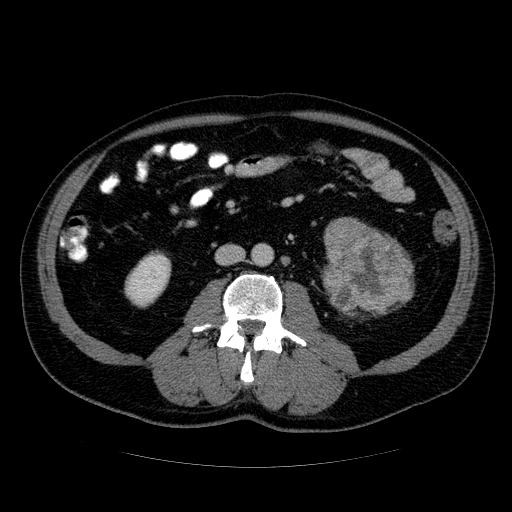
Picture 1: Venous-phase CT, axial slice, soft-tissue window (W 400, L 90).
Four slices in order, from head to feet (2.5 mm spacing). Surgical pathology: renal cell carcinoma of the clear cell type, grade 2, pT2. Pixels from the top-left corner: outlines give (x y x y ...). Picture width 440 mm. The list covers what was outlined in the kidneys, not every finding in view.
The picture shows the right kidney, 53 × 34 mm, about 150 HU; outline (153 251 161 251 170 259 171 265 165 289 154 304 145 308 132 305 124 292 128 273 141 258). The picture shows a mass in the left kidney, 97 × 79 mm, mean 80 HU; outline (342 216 352 216 396 238 407 251 414 264 413 297 404 305 381 315 363 311 359 307 343 312 332 306 325 292 321 276 327 263 323 237 328 223).
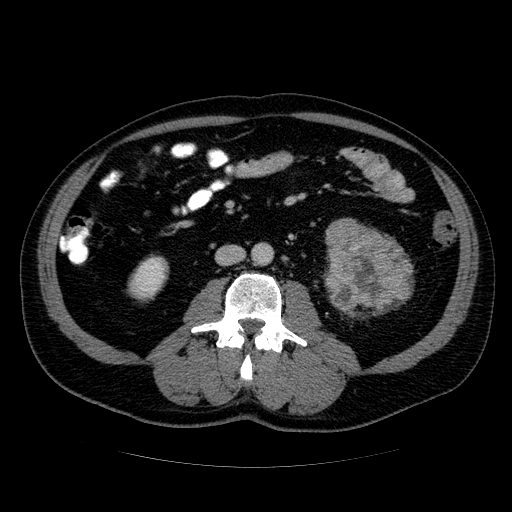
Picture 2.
Right kidney: 44 × 28 mm; outline (153 256 164 258 168 268 167 277 154 298 142 302 129 296 127 283 138 264). The picture shows a mass in the left kidney, 94 × 78 mm, averaging 80 HU; outline (348 217 394 237 413 264 414 283 410 298 396 309 382 313 360 305 345 312 336 309 328 298 324 280 327 263 325 237 330 223).
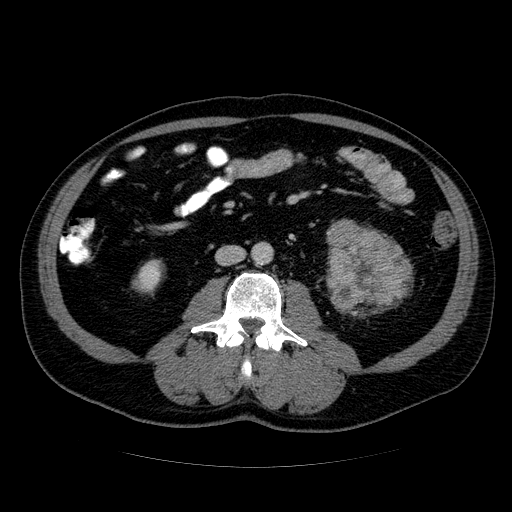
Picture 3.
The right kidney is seen (35 mm in long axis); outline (151 259 160 259 164 264 164 271 161 281 151 295 140 293 131 287 131 282 141 265). A mass in the left kidney is seen (91 × 78 mm, mean 80 HU); outline (345 218 353 220 358 225 369 225 386 236 392 237 396 243 400 245 404 253 409 259 410 263 413 266 413 280 410 294 402 299 398 305 382 311 377 311 373 305 359 304 349 311 338 311 334 307 330 300 326 284 329 247 326 243 326 231 333 221).
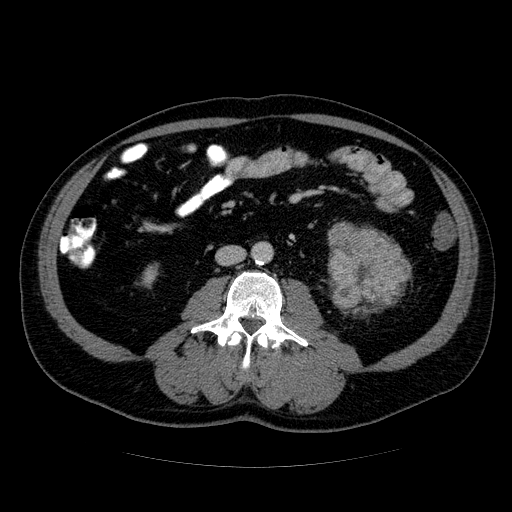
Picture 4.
The right kidney is seen (25 × 14 mm, about 70 HU); outline (158 263 158 274 151 288 137 284 141 281 142 271 148 264). The picture shows a mass in the left kidney, 88 × 75 mm, mean 80 HU; outline (345 221 358 227 369 225 393 237 400 246 412 267 412 276 407 282 404 294 395 305 378 310 361 303 342 311 333 305 328 283 327 265 330 249 327 243 327 232 334 223).